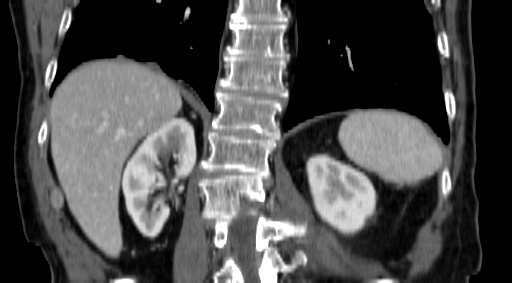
Contrast-enhanced CT, coronal reformat, soft-tissue window (W 450, L 110).
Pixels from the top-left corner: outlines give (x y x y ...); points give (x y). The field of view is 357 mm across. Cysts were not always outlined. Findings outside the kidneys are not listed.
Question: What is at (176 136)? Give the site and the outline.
Answer: Right kidney, 88 × 43 mm; outline (172 118 184 118 194 130 195 164 177 187 173 202 169 202 170 213 158 235 149 239 139 231 126 210 123 191 125 168 145 136).
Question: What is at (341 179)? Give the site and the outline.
Answer: Left kidney, 63 mm in long axis; outline (328 154 351 165 367 176 375 193 375 207 371 217 359 231 346 235 319 217 312 200 305 166 311 155).